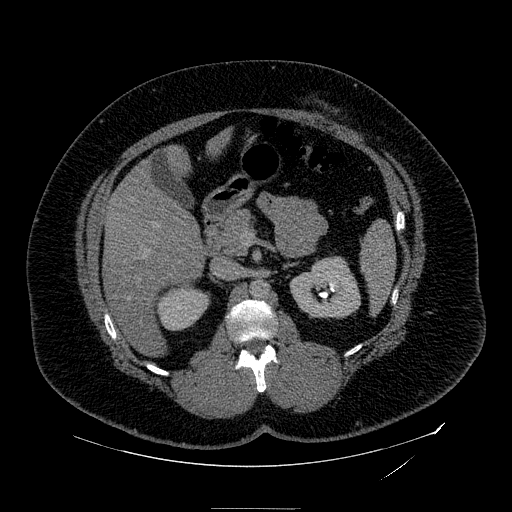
Contrast-enhanced CT, axial slice, soft-tissue window (W 400, L 90).
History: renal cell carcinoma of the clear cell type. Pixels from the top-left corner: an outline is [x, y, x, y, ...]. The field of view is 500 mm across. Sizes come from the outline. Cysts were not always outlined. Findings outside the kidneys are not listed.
[{"finding": "right kidney", "details": "55 × 43 mm, averaging 115 HU", "outline": "[178, 287, 193, 287, 208, 293, 210, 303, 193, 326, 181, 330, 171, 330, 161, 324, 157, 312, 157, 304, 164, 292]"}, {"finding": "left kidney", "details": "73 mm in long axis, averaging 120 HU", "outline": "[333, 256, 342, 257, 359, 290, 358, 309, 342, 318, 310, 317, 293, 299, 290, 281, 309, 271, 317, 260]"}]